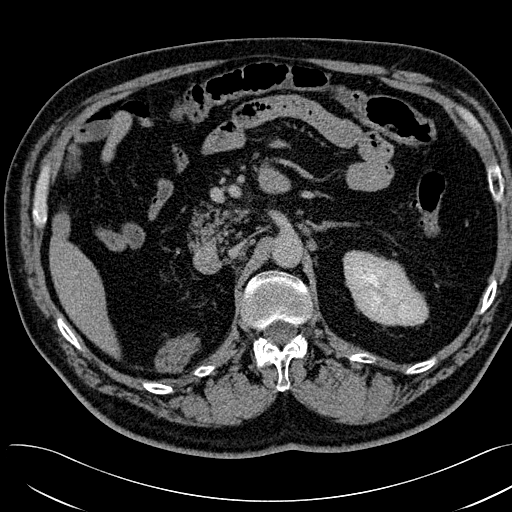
Picture 1: Axial slice of a contrast-enhanced CT (delayed phase), soft-tissue window (W 350, L 50).
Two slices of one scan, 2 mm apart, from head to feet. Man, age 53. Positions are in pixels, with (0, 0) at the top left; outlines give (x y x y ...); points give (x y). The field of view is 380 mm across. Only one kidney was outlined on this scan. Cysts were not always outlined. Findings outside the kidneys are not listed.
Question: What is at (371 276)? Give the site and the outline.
Answer: Left kidney, 7.7 × 4.6 cm, mean 115 HU; outline (363 251 398 262 424 297 428 314 423 322 414 325 385 325 359 311 346 283 343 260 346 253).
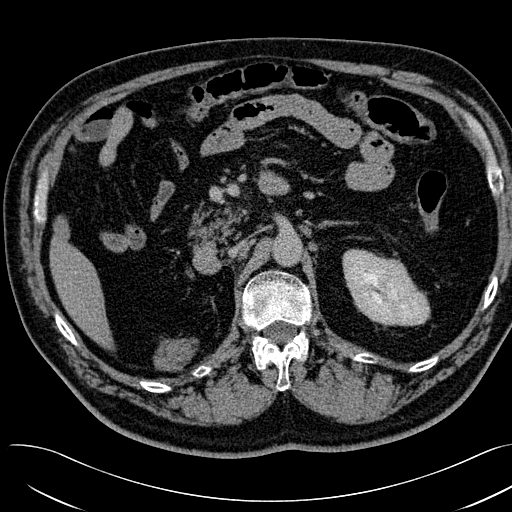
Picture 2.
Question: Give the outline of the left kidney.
Answer: Outline (349 250 364 250 399 261 418 289 424 293 429 307 429 316 423 323 414 325 385 325 370 319 357 309 347 286 343 268 344 253), 7.8 × 4.7 cm, about 115 HU.